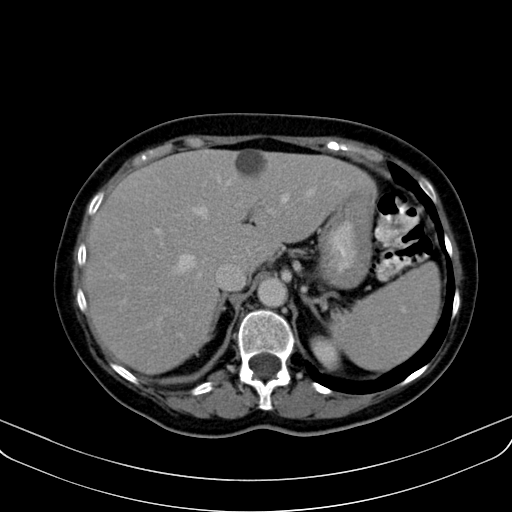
Picture 1: Axial slice of a contrast-enhanced CT (venous phase), soft-tissue window (W 400, L 90).
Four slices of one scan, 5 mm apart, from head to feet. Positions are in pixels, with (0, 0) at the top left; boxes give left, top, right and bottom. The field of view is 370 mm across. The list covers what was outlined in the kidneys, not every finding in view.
- Left kidney: 30 × 16 mm, mean 115 HU; <box>309 335 340 371</box>
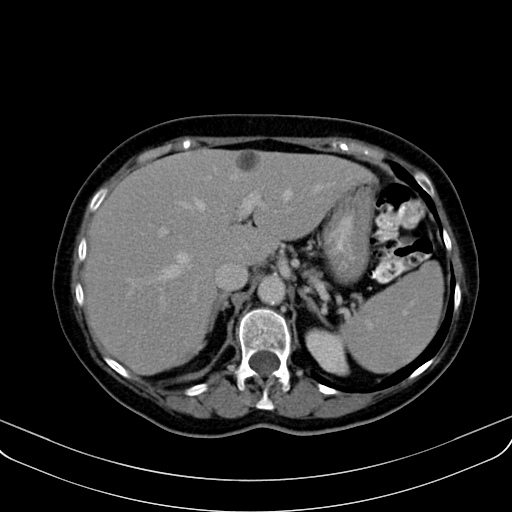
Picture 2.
- Left kidney: 43 mm in long axis, averaging 145 HU; <box>305 328 349 375</box>
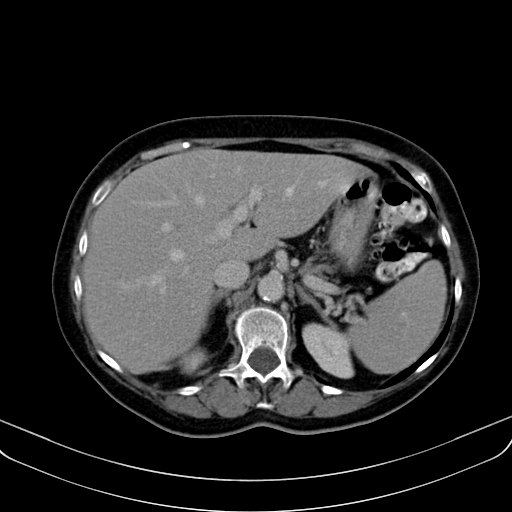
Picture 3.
- Right kidney: 24 × 14 mm, about 85 HU; <box>178 347 208 374</box>
- Left kidney: 51 × 30 mm, averaging 145 HU; <box>302 323 354 378</box>
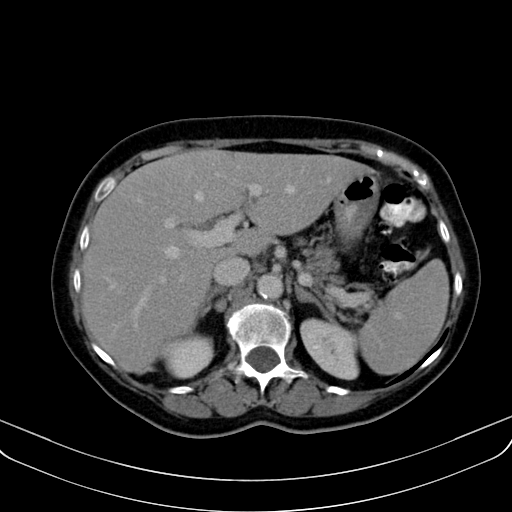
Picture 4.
- Right kidney: 42 mm in long axis, about 135 HU; <box>162 332 214 379</box>
- Left kidney: 56 × 35 mm, mean 140 HU; <box>300 318 358 380</box>